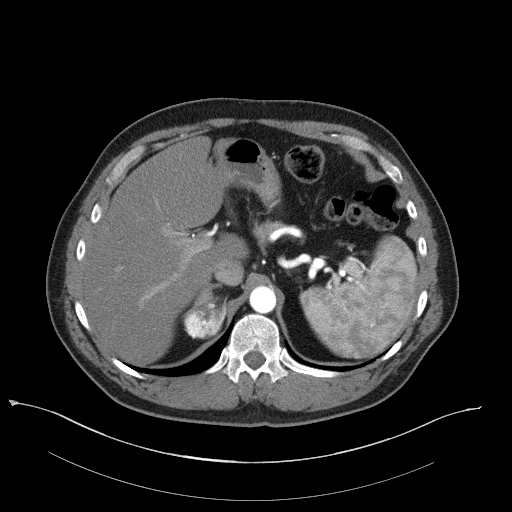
Picture 1: Axial slice of an arterial-phase CT, soft-tissue window (W 400, L 50). 459 mm wide.
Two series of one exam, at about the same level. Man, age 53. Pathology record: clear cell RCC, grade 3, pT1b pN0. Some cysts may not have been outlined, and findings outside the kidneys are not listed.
A tumor in the upper pole of the right kidney is seen (47 mm in long axis, about 105 HU).
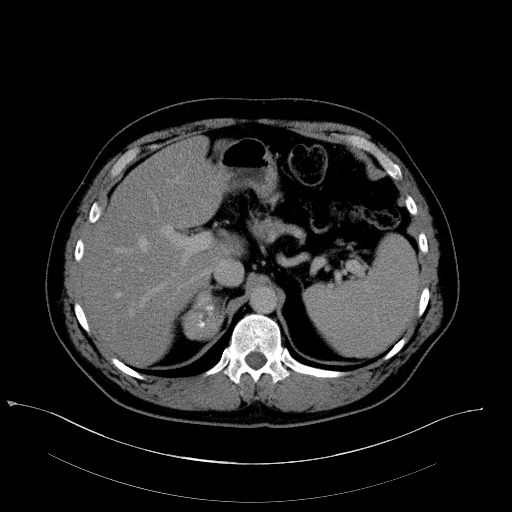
Picture 2: Axial slice of a contrast-enhanced CT, soft-tissue window (W 300, L 70). 456 mm wide.
The picture shows a tumor in the upper pole of the right kidney, 46 × 36 mm, averaging 70 HU.
Mean attenuation of the tumor in the upper pole of the right kidney: 105 HU on picture 1 (arterial phase) and 70 HU on picture 2.